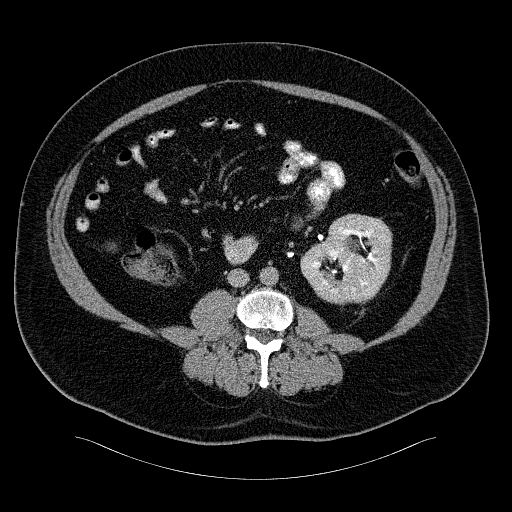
Picture 1: Contrast-enhanced CT, axial slice, soft-tissue window.
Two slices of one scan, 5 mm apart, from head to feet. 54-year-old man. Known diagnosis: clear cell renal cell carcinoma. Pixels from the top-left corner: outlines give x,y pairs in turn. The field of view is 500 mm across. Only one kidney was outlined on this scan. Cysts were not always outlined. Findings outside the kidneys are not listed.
- Left kidney: 97 × 78 mm; outline (347,214,360,214,379,218,391,232,392,242,388,274,379,290,364,302,342,304,329,302,318,296,301,271,301,256,313,244,327,237,330,225,337,218)
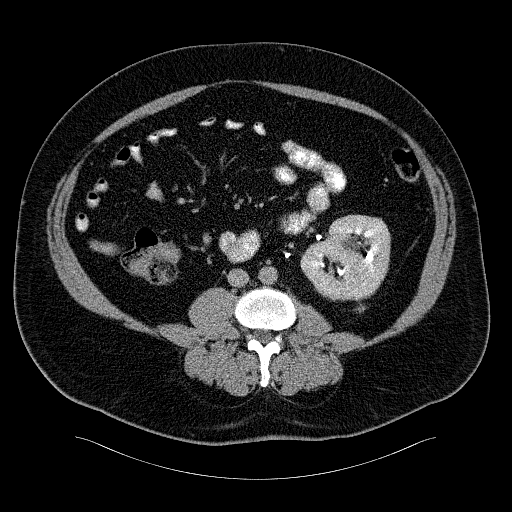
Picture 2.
- Left kidney: 95 mm in long axis; outline (358,214,380,218,388,229,390,247,388,269,375,292,358,300,334,300,323,296,303,273,300,261,310,245,325,239,330,224,340,217)